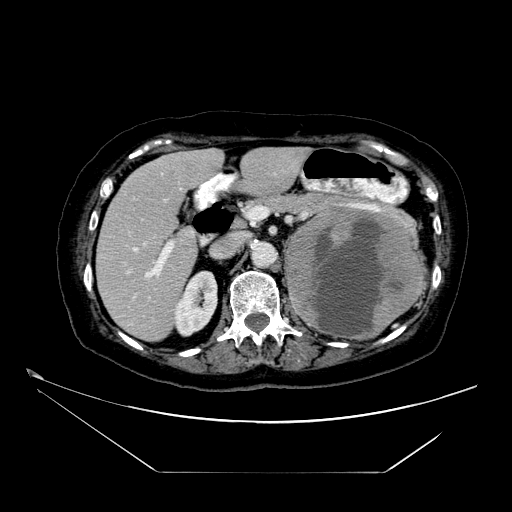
Contrast-enhanced CT, axial slice, soft-tissue window (W 300, L 70).
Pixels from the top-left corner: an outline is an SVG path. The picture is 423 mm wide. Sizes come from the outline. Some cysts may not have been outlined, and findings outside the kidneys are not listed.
| Finding | Details | Position |
|---|---|---|
| Right kidney | 59 × 31 mm | outline M200 271H210L217 285L216 307L202 329L183 336L175 327V307L192 276Z |
| Region outlined for the mass in the left kidney | – | outline M336 202L367 206L376 212L382 227L383 248L392 266L399 272L410 276L423 271L421 289L416 300L379 335L369 339L335 338L312 329L291 305L284 269L288 239L302 223Z |
Pathology of the mass in the left kidney: renal cell carcinoma of the clear cell type.